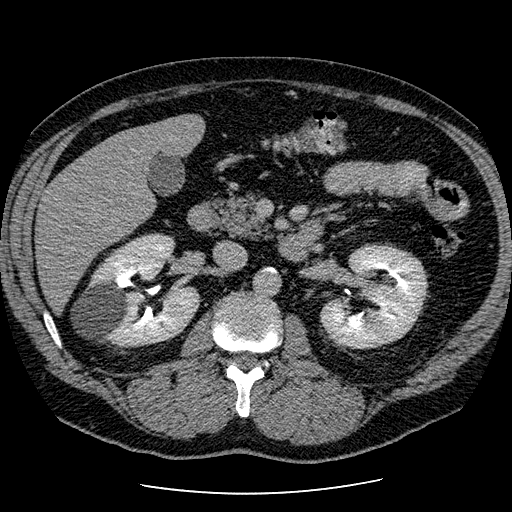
Picture 1: Axial slice of a contrast-enhanced CT (delayed phase), soft-tissue window (W 360, L 60).
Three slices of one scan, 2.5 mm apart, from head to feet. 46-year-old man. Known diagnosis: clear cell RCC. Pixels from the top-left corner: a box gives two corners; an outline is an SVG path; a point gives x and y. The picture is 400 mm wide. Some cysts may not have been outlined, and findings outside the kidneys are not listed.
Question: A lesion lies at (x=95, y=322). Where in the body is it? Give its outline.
Answer: Right renal cyst, 50 mm in long axis, mean 15 HU; outline M100 281H113L126 295L127 313L120 326L99 341L86 339L73 326L71 309L88 286Z.
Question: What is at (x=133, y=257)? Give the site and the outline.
Answer: Right kidney; outline M152 233L168 235L174 241L172 254L180 259L188 278L186 284L195 287L200 300L194 315L180 334L169 340L136 347H119L105 339L120 326L128 313L127 295L110 279L88 285L91 276L109 253L133 239Z.
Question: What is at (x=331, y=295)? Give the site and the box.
Answer: Left kidney (part 1 of 2), 4 mm in long axis; box x1=329 y1=292 x2=332 y2=296.
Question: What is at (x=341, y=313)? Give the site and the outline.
Answer: Left kidney (part 2 of 2), 94 mm in long axis; outline M367 244H384L410 252L420 259L426 277V296L417 320L404 336L391 343L367 348L338 346L329 339L320 320L323 305L328 300L346 296L344 288H348L354 295L359 290L338 284L334 280L342 269H348L351 252Z.
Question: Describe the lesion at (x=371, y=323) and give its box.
Answer: Edge of the mass in the middle part of the left kidney, 8 × 7 mm; box x1=365 y1=317 x2=373 y2=326.
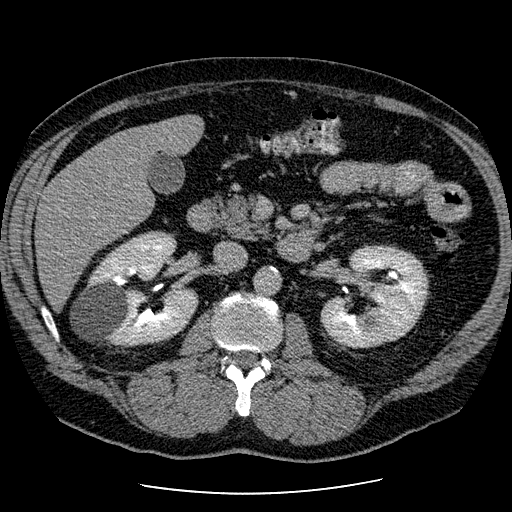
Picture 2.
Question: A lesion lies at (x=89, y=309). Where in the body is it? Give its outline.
Answer: Right renal cyst, 52 × 43 mm, averaging 15 HU; outline M112 280L126 294L128 314L121 327L106 339L89 342L72 328L71 306L86 286Z.
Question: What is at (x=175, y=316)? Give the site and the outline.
Answer: Right kidney; outline M153 230L171 234L176 242L172 256L175 259H180L185 272L150 281H144L133 275L124 288L135 286L147 295L153 285L164 282V286L138 307L140 311L149 305L155 312L162 308L163 304L159 299L170 284L185 275L189 280L186 286L193 289L197 295L198 301L194 312L180 332L166 340L127 347L111 344L106 340L124 323L130 311V303L124 289L113 280L105 279L87 285L89 276L108 252L129 239Z.
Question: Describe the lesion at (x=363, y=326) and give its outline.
Answer: Mass in the middle part of the left kidney, 18 × 15 mm, about 60 HU; outline M370 312L377 315L378 324L370 331H362L356 323L357 316Z.
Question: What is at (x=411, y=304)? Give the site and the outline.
Answer: Left kidney, 93 × 75 mm; outline M369 245H385L412 253L420 261L428 281V294L417 323L396 340L372 347L344 346L330 338L321 321V312L327 300L337 296H345L336 278L342 269L348 267L351 252Z.
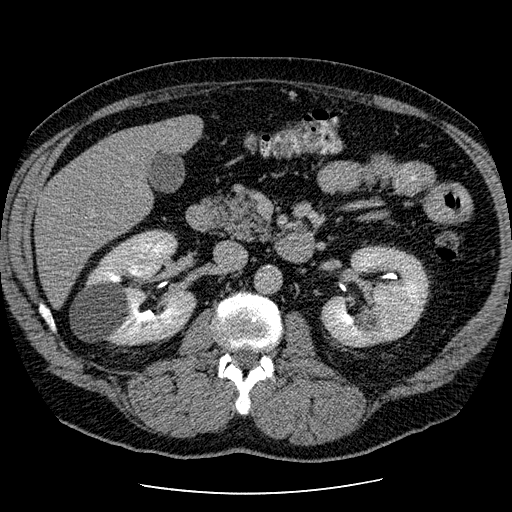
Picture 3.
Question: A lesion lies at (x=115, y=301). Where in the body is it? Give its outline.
Answer: Right renal cyst, 53 × 42 mm, averaging 15 HU; outline M110 280L122 287L130 313L126 322L108 339L85 341L71 328L70 307L86 286Z.
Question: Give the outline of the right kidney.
Answer: Outline M153 229L170 232L177 241L176 251L172 258L175 261L181 259L184 268L168 280L174 283L186 277L188 281L187 289L193 293L196 301L188 320L172 336L157 342L122 346L107 340L127 321L131 312L130 303L122 286L110 280L102 279L85 286L89 274L112 248L133 235Z.
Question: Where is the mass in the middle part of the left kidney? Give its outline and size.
Answer: Outline M364 309L376 311L380 319L379 328L368 333H363L357 330L353 324V319L355 314Z, 22 × 19 mm, about 45 HU.
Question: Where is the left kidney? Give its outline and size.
Answer: Outline M369 246H385L414 255L420 261L427 276L428 294L419 319L405 335L392 341L364 347L343 345L330 336L321 319L322 308L325 301L332 297L347 296L349 293H353L355 297V303L348 309L349 314L354 315L352 320L354 327L367 334L377 331L380 326V319L376 311L360 309L367 302L355 283H348V291L345 292L339 290L337 285L342 271L350 267L352 252Z, 92 × 75 mm.